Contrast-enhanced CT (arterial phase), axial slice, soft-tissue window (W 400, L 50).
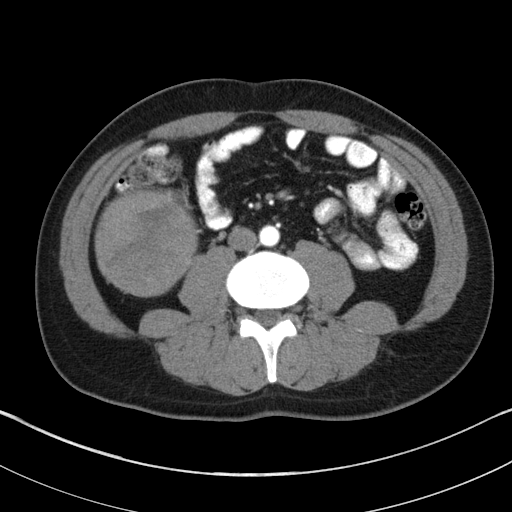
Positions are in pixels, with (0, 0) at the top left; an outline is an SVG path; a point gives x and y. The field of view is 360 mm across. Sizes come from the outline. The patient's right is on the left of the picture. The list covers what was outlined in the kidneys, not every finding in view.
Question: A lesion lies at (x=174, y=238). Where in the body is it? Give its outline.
Answer: Mass in the right kidney, 8.1 × 7.3 cm, about 55 HU; outline M131 192H179L197 230L196 251L185 273L167 291L147 297L124 292L107 282L98 267L95 251L97 225L107 204L118 195Z.
Tissue diagnosis of the mass in the right kidney: chromophobe RCC.